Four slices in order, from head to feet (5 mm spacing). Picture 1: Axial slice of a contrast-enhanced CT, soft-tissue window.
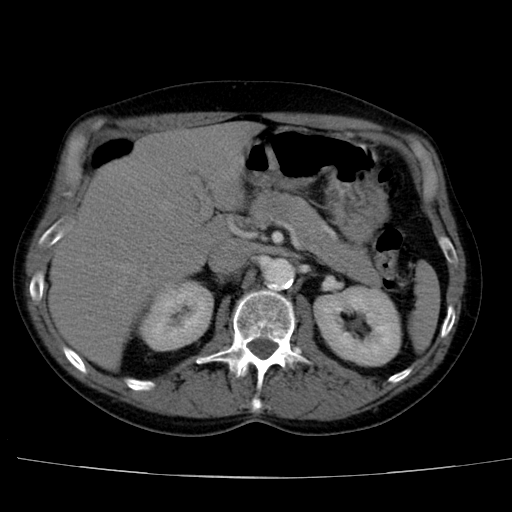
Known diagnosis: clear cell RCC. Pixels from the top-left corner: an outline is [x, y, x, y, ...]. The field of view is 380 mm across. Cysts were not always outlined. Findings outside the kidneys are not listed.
- Right kidney: 63 × 48 mm; outline [186, 279, 201, 282, 212, 293, 213, 298, 210, 322, 204, 334, 197, 341, 176, 350, 156, 351, 149, 348, 139, 336, 138, 326, 152, 296, 169, 283]
- Left kidney: 74 × 59 mm; outline [352, 285, 383, 290, 400, 316, 402, 337, 399, 353, 378, 366, 358, 365, 338, 356, 325, 343, 314, 317, 313, 305, 318, 295]
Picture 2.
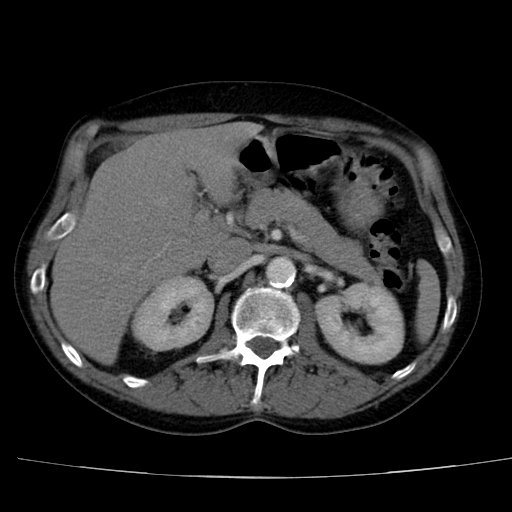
- Right kidney: 68 mm in long axis; outline [177, 275, 197, 276, 213, 295, 212, 317, 205, 334, 179, 349, 156, 352, 135, 341, 130, 329, 131, 319, 139, 303, 154, 286, 164, 279]
- Left kidney: 73 × 61 mm; outline [356, 282, 365, 282, 370, 286, 381, 284, 397, 299, 403, 316, 405, 333, 400, 352, 378, 364, 360, 363, 340, 355, 326, 341, 318, 324, 315, 305, 320, 296, 333, 293]
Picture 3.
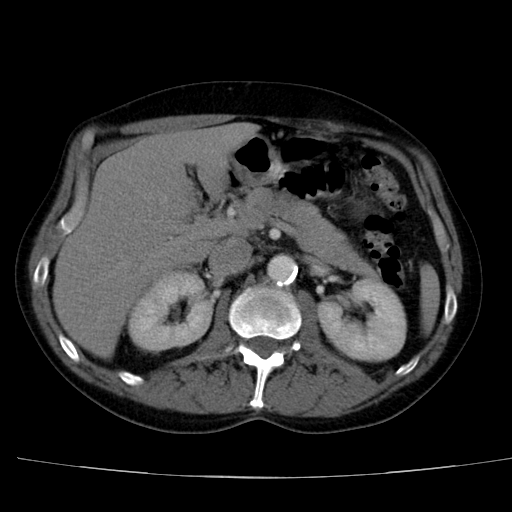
- Right kidney: 71 × 54 mm; outline [186, 270, 198, 273, 214, 301, 211, 320, 205, 333, 188, 345, 156, 353, 139, 348, 129, 337, 127, 322, 131, 309, 154, 281, 172, 271]
- Left kidney: 71 × 62 mm; outline [368, 278, 383, 282, 396, 293, 403, 305, 407, 327, 401, 351, 386, 360, 369, 362, 352, 359, 337, 350, 321, 328, 317, 305, 324, 296, 350, 288, 358, 279]
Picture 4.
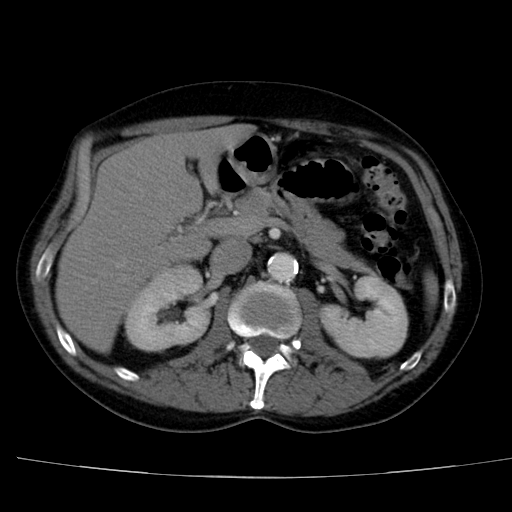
- Right kidney: 75 × 57 mm; outline [186, 264, 198, 269, 210, 305, 210, 319, 205, 333, 193, 342, 182, 346, 174, 345, 161, 352, 147, 352, 130, 345, 126, 339, 123, 324, 127, 307, 136, 293, 156, 272, 165, 267]
- Left kidney: 68 × 63 mm; outline [375, 274, 398, 291, 406, 308, 406, 339, 397, 353, 383, 358, 360, 358, 347, 354, 326, 333, 320, 319, 320, 307, 326, 303, 339, 302, 337, 295, 342, 291, 351, 315, 363, 318, 370, 302, 355, 299, 347, 290, 352, 288, 355, 279, 364, 275]